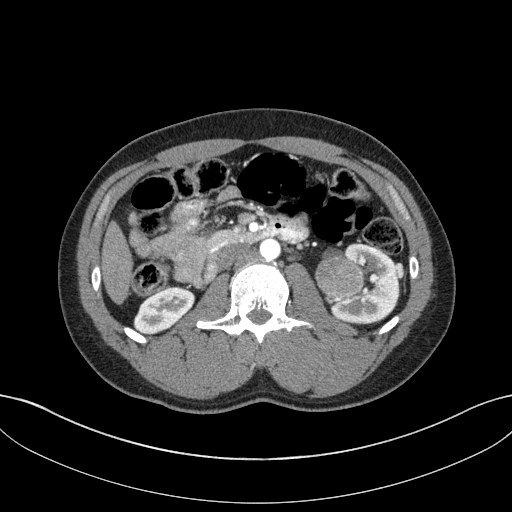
Axial slice of a contrast-enhanced CT (arterial phase), soft-tissue window (W 400, L 40).
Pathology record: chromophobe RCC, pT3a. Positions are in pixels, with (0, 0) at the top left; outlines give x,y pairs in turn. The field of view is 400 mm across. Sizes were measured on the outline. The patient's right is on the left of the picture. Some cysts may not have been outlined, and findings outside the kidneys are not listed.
Right kidney: 52 × 28 mm; outline (171,287,179,287,193,294,194,299,191,306,177,322,154,333,145,333,135,327,134,319,139,307,149,297). Tumor in the left kidney: 40 mm in long axis; outline (328,252,340,253,354,261,360,269,363,283,352,297,328,301,318,286,315,273,319,262). The left kidney is seen (64 × 56 mm); outline (355,243,384,252,396,266,399,291,396,305,385,318,371,323,351,323,338,318,332,313,329,302,352,298,364,283,360,268,342,254,349,245).